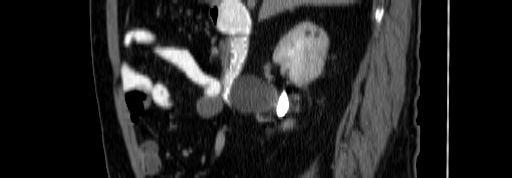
TECHNIQUE: Contrast-enhanced CT, sagittal reformat, soft-tissue window (W 450, L 110).
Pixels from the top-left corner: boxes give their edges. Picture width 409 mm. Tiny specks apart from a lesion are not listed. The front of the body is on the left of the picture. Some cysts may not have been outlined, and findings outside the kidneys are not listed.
FINDINGS:
1. Cyst in the middle part of the right kidney: 3.8 cm in long axis; box (left=230, top=75, right=276, bottom=114).
2. The picture shows the right kidney (part 1 of 2), 3.6 × 2.4 cm; box (left=271, top=88, right=299, bottom=130).
3. Right kidney (part 2 of 2): 5.5 cm in long axis; box (left=270, top=22, right=330, bottom=90).